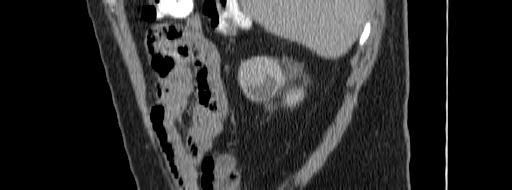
TECHNIQUE: Sagittal reformat of a delayed-phase CT, soft-tissue window.
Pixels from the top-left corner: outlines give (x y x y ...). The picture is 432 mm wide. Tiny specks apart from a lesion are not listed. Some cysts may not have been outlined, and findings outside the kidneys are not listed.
FINDINGS:
1. A left renal mass is seen (42 × 37 mm); outline (253 56 272 56 278 60 281 69 279 85 272 97 257 103 244 94 237 79 238 68 244 59).
2. The picture shows the left kidney, outline (279 60 284 68 292 62 298 63 300 76 305 75 308 81 303 99 291 109 283 106 280 95 273 96 280 84 282 70).
IMPRESSION: The left renal mass proved to be clear cell RCC.